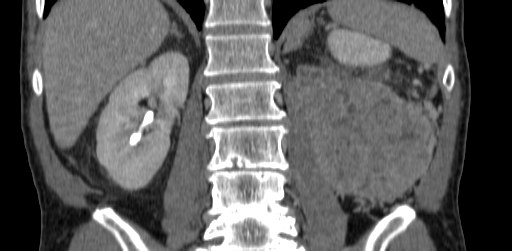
Delayed-phase CT, coronal reformat, soft-tissue window.
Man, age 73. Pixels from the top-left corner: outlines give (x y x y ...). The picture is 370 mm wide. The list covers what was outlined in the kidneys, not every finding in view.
[{"finding": "right kidney", "details": "10.8 × 5.5 cm", "outline": "(169 50 181 52 188 61 189 81 186 98 171 128 166 155 151 181 145 186 136 189 122 188 109 177 97 157 95 131 100 114 107 103 112 90 123 78 135 69 146 67 163 52)"}, {"finding": "left kidney", "details": "4.8 × 2.5 cm", "outline": "(344 28 386 43 391 48 391 53 386 61 370 67 356 67 337 61 330 51 327 38 330 31)"}, {"finding": "tumor in the left kidney", "details": "11.7 cm in long axis", "outline": "(307 68 319 68 326 73 356 76 367 74 390 85 401 97 419 102 424 113 434 126 433 151 426 172 417 179 409 191 391 202 379 203 360 196 337 193 326 181 315 160 310 143 308 121 297 96 299 89 296 76 301 71)"}]
Tissue diagnosis of the tumor in the left kidney: clear cell RCC.